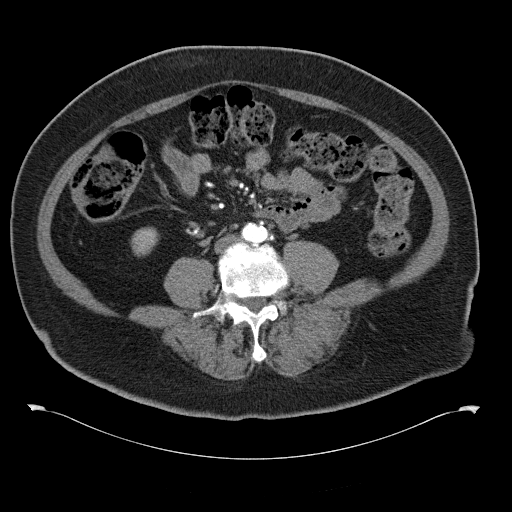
Contrast-enhanced CT, axial slice, soft-tissue window (W 400, L 40).
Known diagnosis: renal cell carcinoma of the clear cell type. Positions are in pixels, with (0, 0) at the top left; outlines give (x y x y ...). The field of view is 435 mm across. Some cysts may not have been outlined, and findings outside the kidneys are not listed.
Right kidney: 28 mm in long axis, about 55 HU; outline (150 227 154 228 157 232 158 236 157 241 151 251 142 255 137 255 135 254 132 250 131 243 133 233 136 230 142 228).